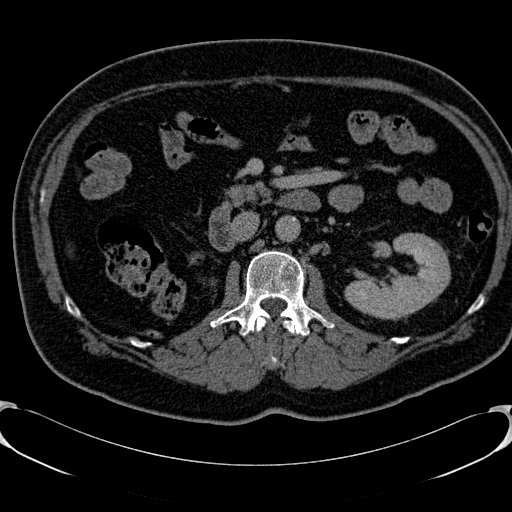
Picture 1: Venous-phase CT, axial slice, soft-tissue window (W 450, L 110).
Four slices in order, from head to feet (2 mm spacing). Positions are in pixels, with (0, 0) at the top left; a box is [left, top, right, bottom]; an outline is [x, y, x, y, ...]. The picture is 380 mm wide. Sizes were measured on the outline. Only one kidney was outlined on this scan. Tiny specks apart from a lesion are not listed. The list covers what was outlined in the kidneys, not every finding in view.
FINDINGS: The picture shows the left kidney, outline [401, 233, 422, 233, 436, 240, 446, 252, 451, 273, 448, 286, 435, 300, 404, 317, 384, 319, 364, 313, 345, 297, 346, 286, 356, 279, 359, 272, 381, 279, 388, 273, 390, 266, 402, 274, 415, 274, 416, 264, 411, 256, 395, 252, 387, 257, 380, 256, 385, 245, 391, 246, 393, 238].
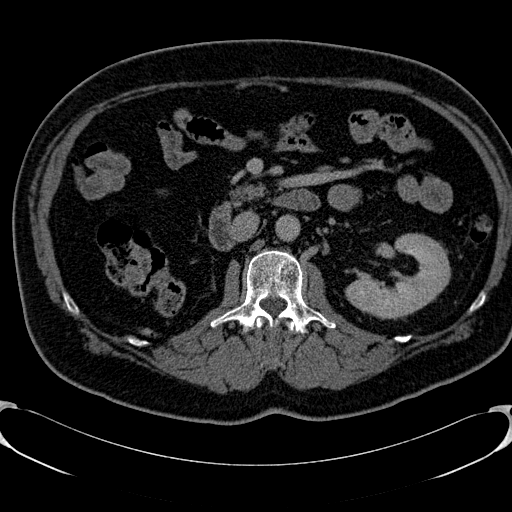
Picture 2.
FINDINGS: Left kidney: outline [405, 233, 421, 233, 434, 238, 443, 246, 447, 253, 450, 267, 450, 279, 435, 300, 401, 317, 382, 318, 361, 311, 347, 298, 346, 288, 357, 279, 360, 272, 367, 273, 375, 279, 384, 281, 386, 286, 392, 287, 397, 279, 389, 274, 392, 269, 410, 276, 417, 271, 417, 262, 410, 255, 397, 253, 393, 258, 386, 258, 381, 255, 385, 245, 393, 246, 396, 237].
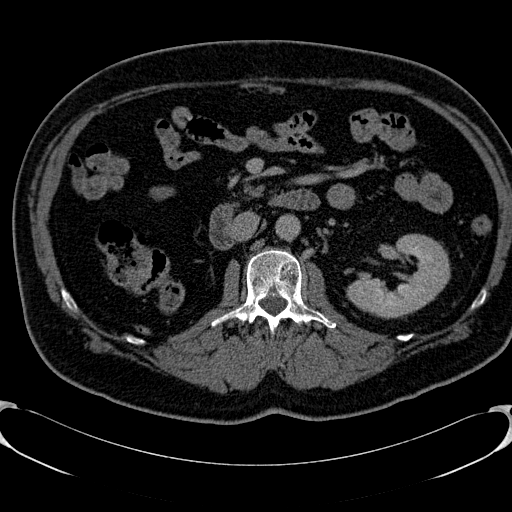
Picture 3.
FINDINGS:
1. The left kidney (part 1 of 2) is seen (5 mm in long axis); box [372, 261, 378, 264].
2. The left kidney (part 2 of 2) is seen; outline [404, 234, 424, 234, 436, 240, 446, 250, 450, 267, 448, 282, 434, 300, 410, 313, 389, 318, 377, 316, 359, 309, 347, 297, 347, 288, 362, 272, 384, 281, 391, 290, 401, 280, 393, 272, 410, 275, 416, 270, 413, 257, 410, 257, 411, 262, 405, 260, 403, 263, 399, 259, 385, 258, 381, 254, 385, 245, 394, 245].
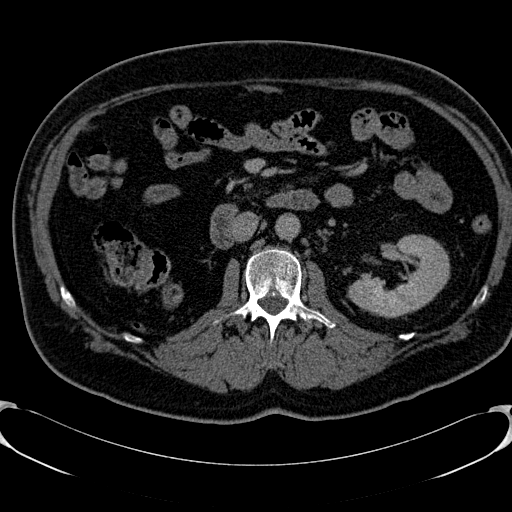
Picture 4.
FINDINGS:
1. Left kidney (part 1 of 2): 8 × 4 mm; box [371, 259, 380, 264].
2. The left kidney (part 2 of 2) is seen; outline [407, 234, 422, 234, 435, 239, 446, 251, 450, 266, 449, 279, 433, 300, 411, 312, 394, 317, 376, 315, 361, 309, 348, 296, 349, 287, 363, 273, 371, 273, 373, 276, 385, 280, 384, 286, 387, 289, 393, 289, 397, 284, 405, 282, 398, 274, 405, 273, 402, 263, 382, 256, 383, 244, 394, 245, 399, 238].